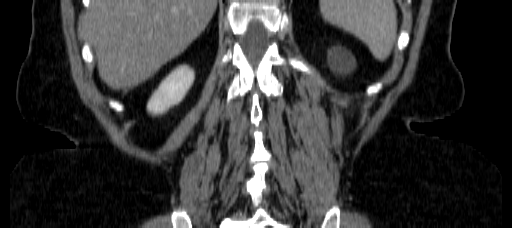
TECHNIQUE: Coronal reformat of a delayed-phase CT, soft-tissue window.
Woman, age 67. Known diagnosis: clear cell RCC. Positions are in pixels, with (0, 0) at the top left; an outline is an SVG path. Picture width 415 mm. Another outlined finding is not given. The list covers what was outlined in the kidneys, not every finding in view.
FINDINGS:
1. Right kidney: outline M176 65H191L194 72V79L191 88L182 100L160 116H152L146 109V102L158 83Z.
2. Left renal cyst: 27 × 22 mm; outline M342 46L351 53L354 59V66L350 73L342 75L334 73L330 70L328 64V56L331 47Z.